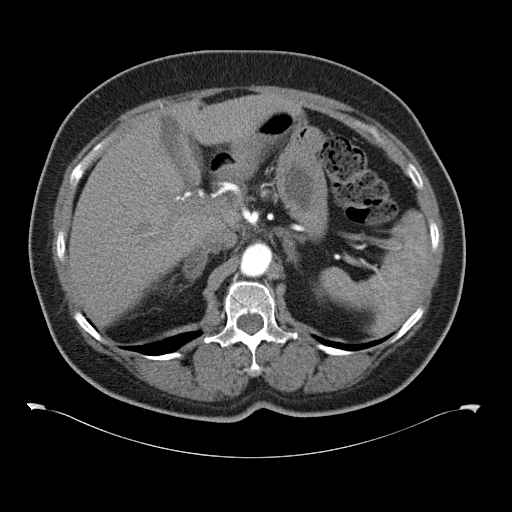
Picture 1: Contrast-enhanced CT, axial slice, soft-tissue window (W 400, L 40).
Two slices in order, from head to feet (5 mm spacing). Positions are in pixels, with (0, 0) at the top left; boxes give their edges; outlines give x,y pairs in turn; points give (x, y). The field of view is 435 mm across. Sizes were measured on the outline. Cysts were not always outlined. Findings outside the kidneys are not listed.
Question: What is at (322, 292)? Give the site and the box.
Answer: Left kidney, 1.0 cm in long axis; box (left=314, top=286, right=324, bottom=297).
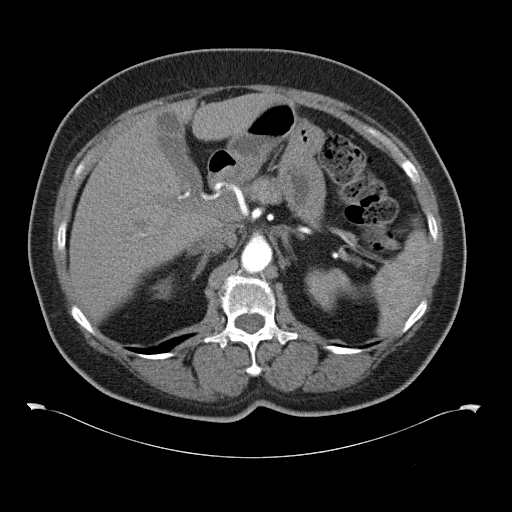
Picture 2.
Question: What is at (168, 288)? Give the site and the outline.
Answer: Right kidney, 2.1 × 1.5 cm; outline (167,278,171,278,171,288,169,297,155,297,158,291,154,288,155,284).
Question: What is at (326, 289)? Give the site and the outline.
Answer: Left kidney, 3.9 cm in long axis; outline (311,268,339,271,344,277,337,290,335,304,329,310,323,310,307,290,305,278).